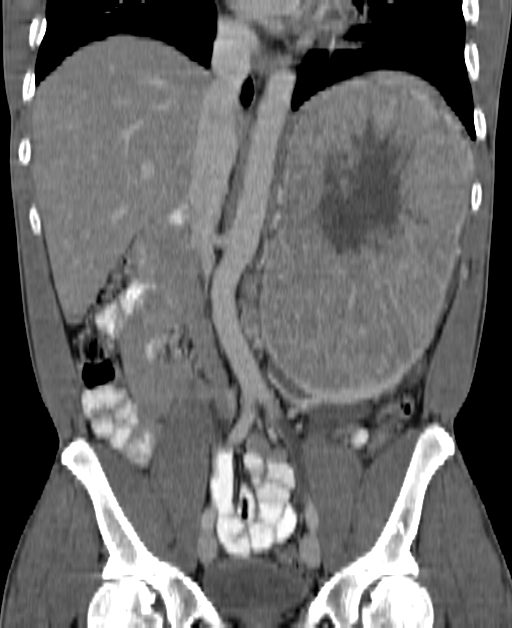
Contrast-enhanced CT, coronal reformat, soft-tissue window (W 450, L 110).
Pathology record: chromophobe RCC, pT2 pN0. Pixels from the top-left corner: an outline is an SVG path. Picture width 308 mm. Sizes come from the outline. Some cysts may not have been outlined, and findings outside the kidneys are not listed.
The left kidney is seen (about 145 HU); outline M307 384L315 389H369L378 384H392L394 386L379 397L365 398L358 403H322L309 397L297 385Z. The region outlined for the tumor in the left kidney is seen; outline M345 80H369L374 84L387 85L394 90H420L451 110L463 125L470 140L473 156V172L466 196V213L458 240L459 252L443 312L432 341L422 357L397 383H377L369 388H315L307 383H296L285 377L272 362L259 331V295L264 273V255L271 242L282 212L278 195L290 136L299 111L305 101L319 91Z.